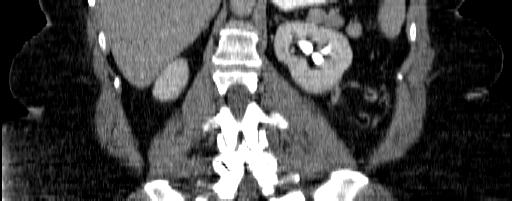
Delayed-phase CT, coronal reformat, soft-tissue window.
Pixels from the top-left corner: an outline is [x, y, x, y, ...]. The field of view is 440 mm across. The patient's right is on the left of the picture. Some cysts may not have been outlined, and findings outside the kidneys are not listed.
[{"finding": "right kidney", "details": "43 × 25 mm", "outline": "[178, 58, 186, 59, 188, 65, 188, 80, 181, 92, 175, 98, 171, 99, 168, 101, 161, 101, 153, 95, 153, 88, 157, 75, 167, 64]"}, {"finding": "left kidney", "details": "72 × 60 mm", "outline": "[304, 20, 336, 29, 346, 36, 352, 50, 352, 60, 332, 89, 324, 92, 307, 92, 292, 80, 288, 67, 278, 59, 273, 46, 277, 29, 284, 21]"}]